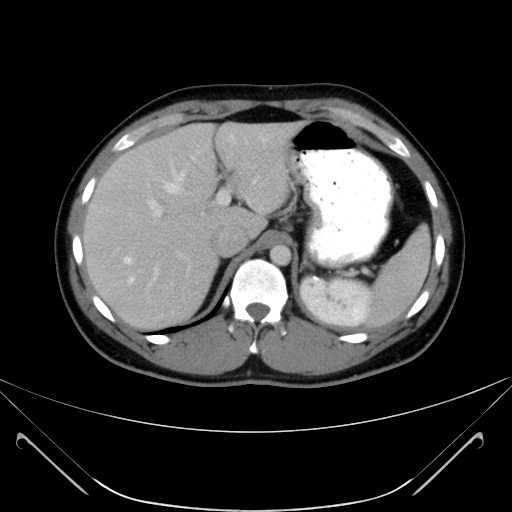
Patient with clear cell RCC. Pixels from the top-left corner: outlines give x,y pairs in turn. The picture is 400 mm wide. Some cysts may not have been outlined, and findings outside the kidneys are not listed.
The picture shows the left kidney, 61 mm in long axis, averaging 155 HU; outline (307,275,340,276,361,280,368,285,371,293,367,319,353,327,329,326,315,321,301,304,299,290,301,277).
Venous-phase CT, axial slice, soft-tissue window (W 360, L 60).